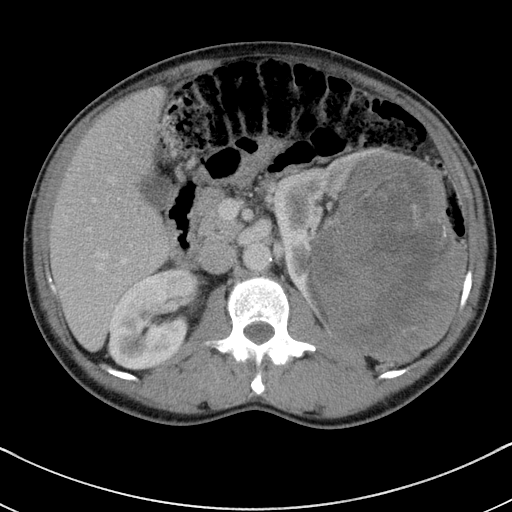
Picture 1: Axial slice of a venous-phase CT, soft-tissue window.
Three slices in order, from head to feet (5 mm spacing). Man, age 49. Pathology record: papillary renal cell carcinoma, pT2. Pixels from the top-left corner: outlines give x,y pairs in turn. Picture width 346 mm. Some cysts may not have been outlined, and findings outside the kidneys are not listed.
FINDINGS:
1. Right kidney: 80 mm in long axis; outline (181,269,189,271,196,279,196,291,190,306,179,310,187,317,188,326,178,351,169,359,146,369,128,369,116,363,109,352,110,323,115,305,123,293,145,277,161,271).
2. The picture shows the left kidney, outline (334,163,329,176,335,186,335,209,317,230,310,244,309,289,312,306,287,274,279,227,273,211,273,195,277,183,285,176,312,168,326,168).
3. A left renal mass is seen (146 × 106 mm); outline (379,149,412,155,440,172,445,192,445,213,466,251,465,270,446,332,435,345,423,350,411,361,400,364,377,360,334,340,325,330,312,303,310,289,311,243,337,204,336,185,330,176,333,165,337,161).
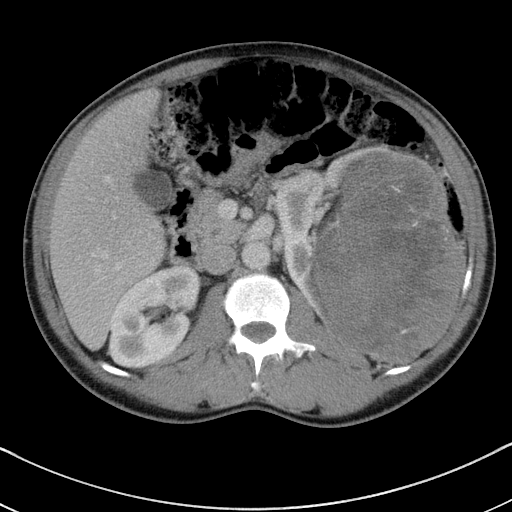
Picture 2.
FINDINGS:
1. The picture shows the right kidney, 83 × 51 mm; outline (187,266,198,274,200,284,193,309,187,313,190,322,188,331,174,351,158,362,141,367,123,366,113,362,109,352,111,317,121,296,135,283,168,267).
2. The picture shows the left kidney, outline (338,166,336,205,332,219,318,234,313,247,311,280,316,311,287,272,283,238,274,212,274,197,281,182,306,170,323,172).
3. The picture shows a left renal mass, 147 × 105 mm; outline (377,148,414,154,431,164,441,175,446,195,448,220,464,245,465,264,450,323,440,340,406,363,376,361,337,341,317,312,312,281,317,236,332,220,337,205,338,168,345,161).
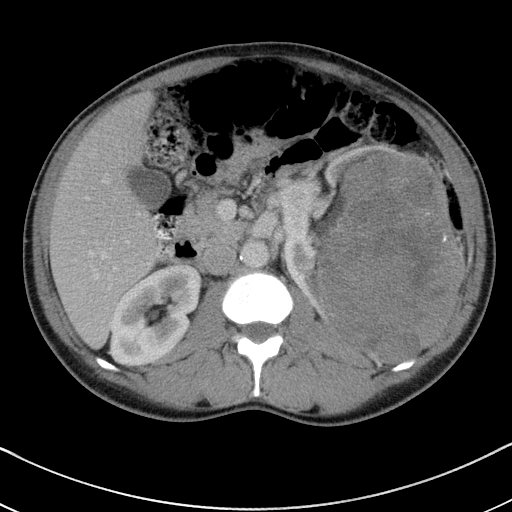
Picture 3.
FINDINGS:
1. Right kidney: 83 × 49 mm; outline (182,264,193,267,200,275,199,299,194,311,188,315,189,325,181,340,171,351,151,363,125,365,114,361,110,352,111,321,121,296,145,277,163,267).
2. The left kidney is seen (92 × 38 mm); outline (315,175,321,180,324,193,330,190,326,176,335,183,335,214,317,247,314,275,319,307,317,311,288,274,282,250,279,193,291,180).
3. The picture shows a left renal mass, 146 × 101 mm; outline (387,148,423,156,441,176,448,219,460,237,464,257,463,279,444,335,410,359,393,364,377,362,338,339,318,313,315,281,318,247,334,220,342,179,338,174,346,162,373,150).